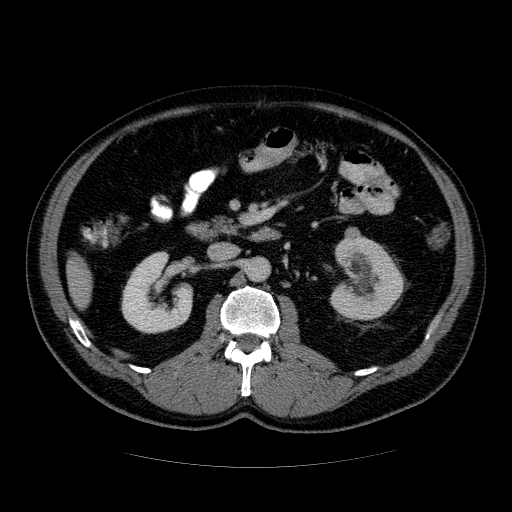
Picture 1: Contrast-enhanced CT (venous phase), axial slice, soft-tissue window (W 400, L 90).
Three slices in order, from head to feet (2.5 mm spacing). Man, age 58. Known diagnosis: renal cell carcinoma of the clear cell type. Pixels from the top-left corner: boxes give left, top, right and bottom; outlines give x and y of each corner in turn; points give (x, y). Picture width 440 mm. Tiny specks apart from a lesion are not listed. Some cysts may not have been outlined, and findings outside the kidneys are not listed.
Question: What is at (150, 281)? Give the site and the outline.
Answer: Right kidney, 73 mm in long axis; <outline>164 251 168 256 166 266 174 264 178 271 169 279 159 296 171 306 172 289 180 283 187 283 193 291 191 311 182 325 173 329 154 333 141 332 129 325 123 316 122 292 131 271 142 259 155 252</outline>.
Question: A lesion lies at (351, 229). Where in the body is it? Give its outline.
Answer: Outer part of the mass in the left kidney (part 1 of 2), 14 mm in long axis; <outline>349 227 355 227 359 230 360 236 354 241 347 240 345 237 345 231</outline>.
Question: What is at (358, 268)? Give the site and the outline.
Answer: Outer part of the mass in the left kidney (part 2 of 2), 17 mm in long axis; <outline>361 253 366 256 368 263 367 269 354 271 351 262 354 254</outline>.
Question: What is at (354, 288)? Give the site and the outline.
Answer: Left kidney, 75 × 67 mm; <outline>361 236 380 244 401 271 403 290 401 296 389 311 378 318 368 320 345 318 334 311 329 299 333 286 348 278 337 263 334 253 336 244 344 238 354 242</outline>.
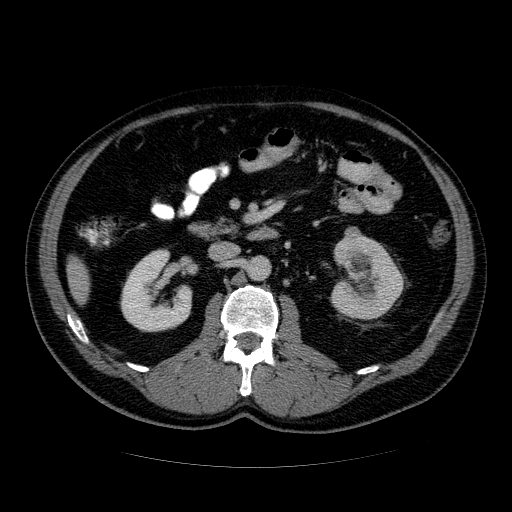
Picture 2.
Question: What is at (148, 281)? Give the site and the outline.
Answer: Right kidney, 74 × 62 mm; <outline>167 249 169 253 168 263 175 264 178 270 163 286 154 303 162 299 169 300 176 287 188 285 192 293 188 318 173 328 155 332 141 331 128 323 121 311 122 287 129 271 141 258 151 251</outline>.
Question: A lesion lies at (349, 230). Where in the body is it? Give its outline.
Answer: Outer part of the mass in the left kidney (part 1 of 2), 15 × 14 mm; <outline>349 226 357 227 361 234 358 239 352 241 347 240 344 236 345 229</outline>.
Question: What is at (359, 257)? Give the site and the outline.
Answer: Outer part of the mass in the left kidney (part 2 of 2), 18 × 16 mm; <outline>359 252 363 253 370 258 370 265 367 270 357 270 354 269 351 263 351 259 354 253</outline>.
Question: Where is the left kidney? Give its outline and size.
Answer: <outline>362 235 372 238 385 247 401 272 403 287 400 296 377 318 350 318 337 311 330 300 336 281 347 276 344 269 339 269 333 257 335 244 343 237 352 242</outline>, 76 mm in long axis.
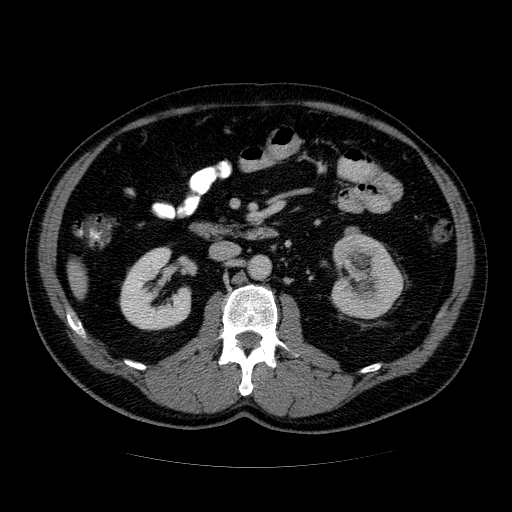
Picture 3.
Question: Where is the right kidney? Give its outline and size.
Answer: <outline>167 247 171 252 167 263 174 264 176 270 163 285 152 304 160 304 185 285 191 292 190 311 187 318 174 326 144 330 128 321 121 311 121 286 129 269 142 255 155 248</outline>, 74 mm in long axis.
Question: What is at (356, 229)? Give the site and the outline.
Answer: Edge of the mass in the left kidney (part 1 of 4), 15 mm in long axis; <outline>352 226 359 228 360 235 357 238 350 240 344 236 344 232 347 227</outline>.
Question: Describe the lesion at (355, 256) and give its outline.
Answer: Edge of the mass in the left kidney (part 2 of 4), 20 × 16 mm; <outline>353 251 363 252 371 257 371 263 368 269 359 270 351 264 350 255</outline>.
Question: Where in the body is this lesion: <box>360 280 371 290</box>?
Answer: Edge of the mass in the left kidney (part 3 of 4), 13 × 3 mm.
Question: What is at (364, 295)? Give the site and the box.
Answer: Edge of the mass in the left kidney (part 4 of 4), 11 × 5 mm; <box>361 291 373 297</box>.
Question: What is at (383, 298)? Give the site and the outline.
Answer: Left kidney, 76 × 65 mm, about 120 HU; <outline>362 234 378 240 386 248 401 272 401 294 388 311 376 318 349 316 333 305 331 293 338 273 333 260 333 247 342 237 352 241</outline>.